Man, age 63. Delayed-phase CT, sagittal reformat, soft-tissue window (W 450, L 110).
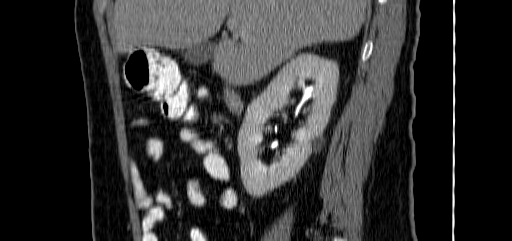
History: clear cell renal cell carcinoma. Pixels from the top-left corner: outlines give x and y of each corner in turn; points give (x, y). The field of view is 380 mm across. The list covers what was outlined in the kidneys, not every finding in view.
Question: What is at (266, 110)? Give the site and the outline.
Answer: Right kidney, mean 160 HU; <outline>312 53 331 59 338 65 339 82 322 134 309 139 311 153 294 177 268 193 254 197 247 191 240 175 237 148 238 132 249 105 282 66 297 55</outline>.